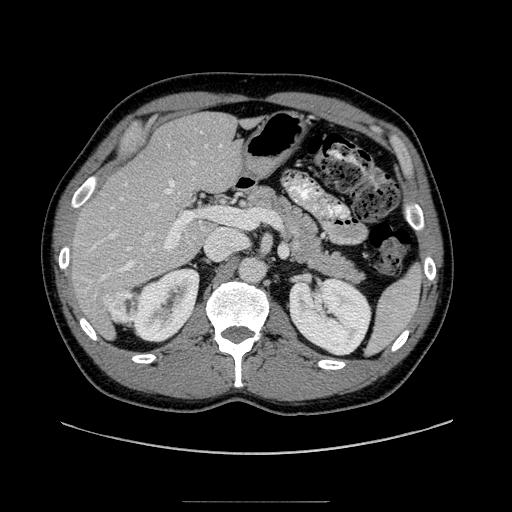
Picture 1: Axial slice of a contrast-enhanced CT, soft-tissue window.
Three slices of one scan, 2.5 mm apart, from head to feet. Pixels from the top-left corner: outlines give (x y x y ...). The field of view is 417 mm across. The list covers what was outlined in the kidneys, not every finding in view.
The region outlined for the tumor in the right kidney is seen; outline (126 290 138 294 140 298 140 307 133 320 122 323 113 322 109 312 102 302 101 297 106 292). Right kidney: 71 × 46 mm; outline (186 268 194 270 199 275 197 293 191 314 180 330 160 342 146 341 137 336 130 321 140 310 141 298 138 293 141 288 173 271). Left kidney: 73 × 58 mm; outline (326 279 336 279 353 286 366 297 370 318 363 339 353 352 332 354 310 342 297 330 289 310 289 292 292 286 303 282 313 289).
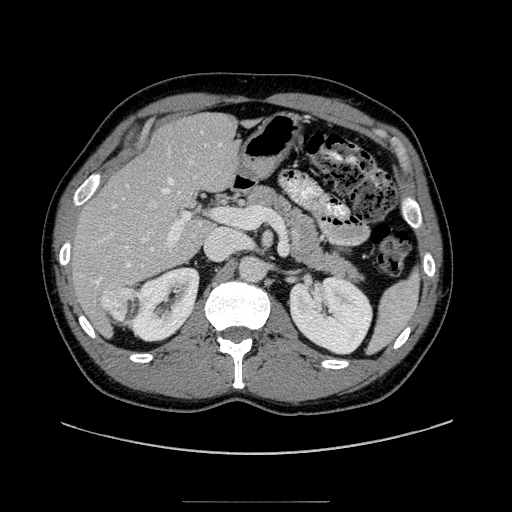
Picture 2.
The picture shows the region outlined for the tumor in the right kidney, outline (119 286 131 287 138 291 144 302 144 307 132 322 126 325 116 325 106 317 99 303 99 297 103 289). The picture shows the right kidney, 73 × 49 mm; outline (188 267 196 270 199 276 196 296 190 314 180 328 158 341 146 341 135 336 128 324 140 314 145 303 134 288 174 269). The left kidney is seen (73 × 58 mm); outline (339 277 356 286 366 295 372 316 364 338 353 352 333 353 310 341 298 330 289 305 292 286 300 283 314 286 325 278).
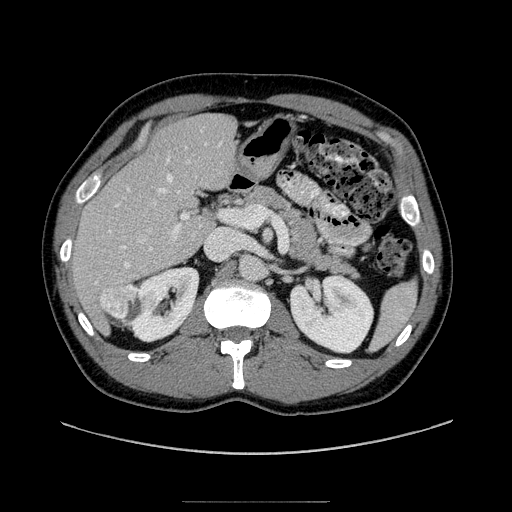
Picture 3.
The region outlined for the tumor in the right kidney is seen; outline (133 285 138 287 144 297 145 310 131 323 119 326 104 316 99 305 99 295 102 289 107 287). Right kidney: 74 × 50 mm; outline (190 267 196 269 199 280 192 308 177 330 150 342 134 336 126 325 145 311 146 301 134 285 169 269). The picture shows the left kidney, 72 × 59 mm; outline (339 275 360 287 373 311 371 323 361 343 349 353 339 353 310 340 299 330 291 312 290 293 295 286 313 286 328 276).
Tissue diagnosis of the tumor in the right kidney: clear cell RCC.